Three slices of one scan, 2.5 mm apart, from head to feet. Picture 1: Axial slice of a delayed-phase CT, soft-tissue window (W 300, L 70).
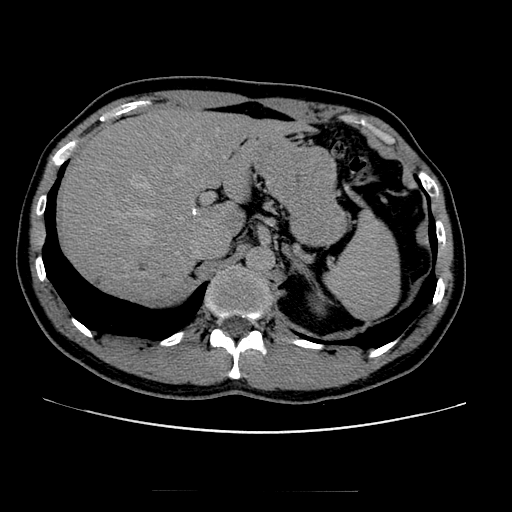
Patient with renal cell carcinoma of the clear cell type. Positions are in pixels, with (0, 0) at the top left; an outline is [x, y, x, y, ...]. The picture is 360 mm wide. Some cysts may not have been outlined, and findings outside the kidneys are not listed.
FINDINGS: Left kidney: 18 mm in long axis; outline [309, 295, 314, 295, 321, 300, 323, 296, 326, 299, 324, 315, 319, 315, 311, 308, 309, 303].
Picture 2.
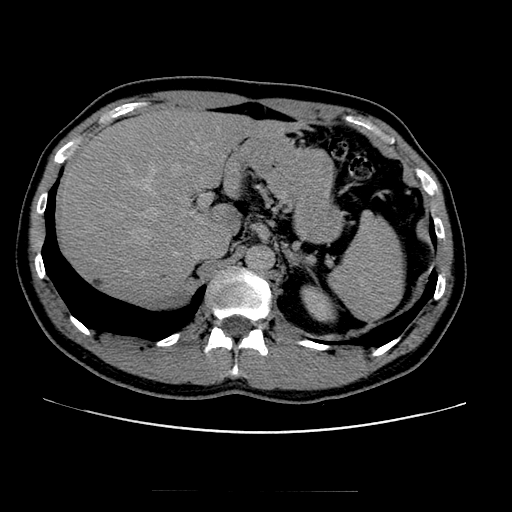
FINDINGS: The left kidney is seen (33 mm in long axis); outline [306, 285, 316, 286, 321, 288, 329, 296, 334, 304, 336, 311, 336, 317, 334, 321, 328, 322, 319, 321, 311, 317, 308, 314, 301, 296, 301, 289, 302, 286].
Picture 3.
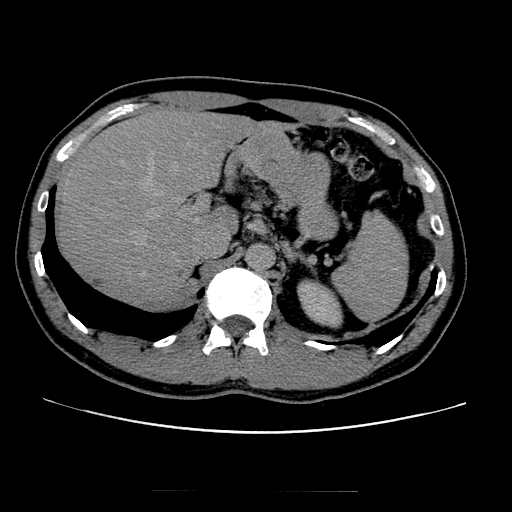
FINDINGS: The left kidney is seen (43 × 26 mm); outline [303, 278, 316, 279, 330, 287, 337, 295, 342, 312, 342, 322, 336, 329, 312, 321, 304, 314, 296, 291, 296, 286].